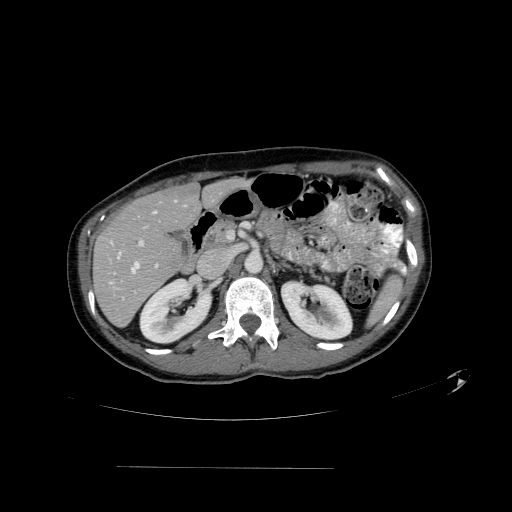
Venous-phase CT, axial slice, soft-tissue window.
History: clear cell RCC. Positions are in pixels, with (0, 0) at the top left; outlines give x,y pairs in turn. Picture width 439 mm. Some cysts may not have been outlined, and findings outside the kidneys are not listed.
- Right kidney: 6.8 × 4.6 cm; outline (184,278,194,287,191,297,179,309,180,315,196,297,196,290,211,294,211,304,206,317,194,330,168,343,158,343,144,338,139,325,140,313,150,296,166,283)
- Left kidney: 7.2 × 4.4 cm; outline (295,280,307,285,322,284,336,290,351,316,351,331,341,338,326,339,314,337,302,330,290,319,283,304,283,283)